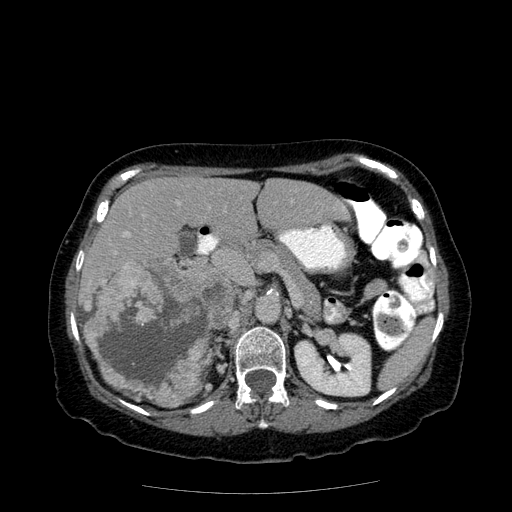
Picture 1: Axial slice of a contrast-enhanced CT (delayed phase), soft-tissue window.
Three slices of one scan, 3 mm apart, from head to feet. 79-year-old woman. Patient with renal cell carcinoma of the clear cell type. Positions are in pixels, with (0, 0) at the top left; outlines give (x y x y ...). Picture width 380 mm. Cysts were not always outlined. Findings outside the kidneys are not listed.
A right renal mass is seen (11.9 × 10.8 cm); outline (166 259 173 259 179 266 185 268 194 259 201 259 220 271 233 286 235 295 233 313 226 328 212 332 209 346 210 365 204 375 201 391 178 406 160 406 137 393 116 388 106 383 97 361 85 343 82 331 85 320 95 310 97 293 108 283 121 265 126 263 134 262 150 264). Left kidney: 6.5 × 5.1 cm; outline (344 333 360 335 369 344 371 353 369 391 359 396 340 396 316 390 299 373 294 355 295 346 301 341 310 342 325 361 330 342).
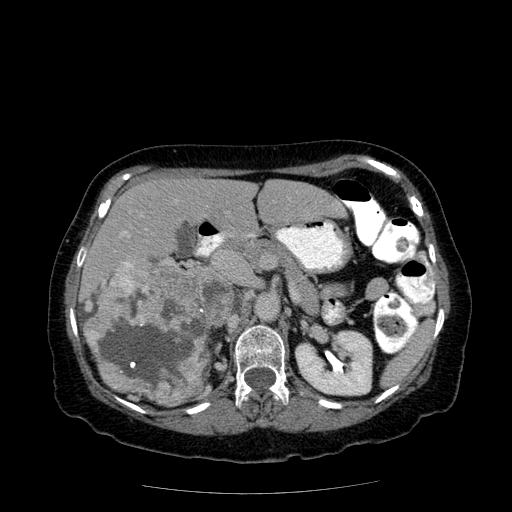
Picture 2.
A right renal mass is seen (11.9 × 11.1 cm); outline (171 258 185 269 194 263 200 263 210 266 231 285 233 299 231 311 225 323 211 329 209 333 208 363 203 375 203 390 199 397 175 406 164 406 135 392 115 390 103 381 82 328 86 318 96 311 98 293 123 261 133 259 157 261). The left kidney is seen (6.4 × 5.2 cm); outline (342 331 362 334 372 348 370 390 360 395 336 395 317 390 299 372 295 356 296 348 300 344 309 344 325 360 324 350 330 349 335 334).
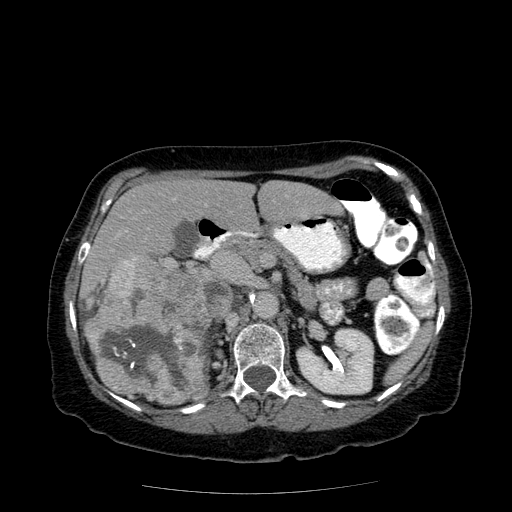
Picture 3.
The picture shows a right renal mass, 11.8 × 11.5 cm; outline (133 256 149 256 157 258 170 257 181 267 202 265 230 287 232 297 229 309 221 321 212 322 207 332 205 344 208 356 205 369 206 387 199 398 175 405 163 405 148 400 139 393 125 394 113 390 101 380 83 325 86 318 94 314 110 273 122 259). The left kidney is seen (6.2 × 5.3 cm); outline (346 328 361 331 373 346 372 386 361 394 323 392 302 376 296 352 302 347 310 347 325 360 321 347 324 345 332 346 335 331).